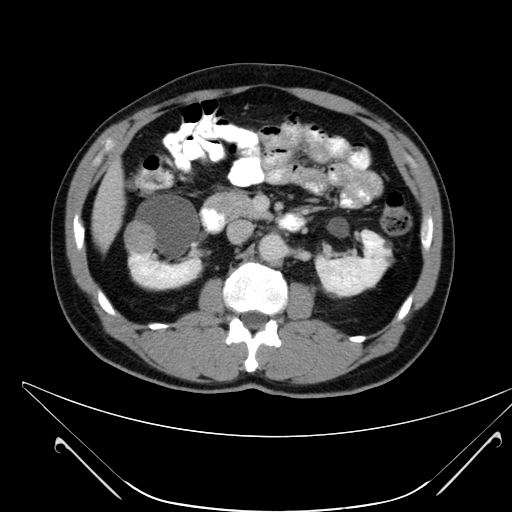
Picture 1: Contrast-enhanced CT (venous phase), axial slice, soft-tissue window (W 350, L 50).
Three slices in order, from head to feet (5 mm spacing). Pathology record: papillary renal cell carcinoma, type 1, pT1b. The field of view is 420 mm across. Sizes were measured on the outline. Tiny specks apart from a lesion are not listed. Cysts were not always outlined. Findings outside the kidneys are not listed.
FINDINGS:
1. Tumor in the middle part of the right kidney: 34 × 25 mm, mean 70 HU.
2. Right kidney.
3. Outer part of the cyst in the middle part of the left kidney (no. 1): 8 × 4 mm.
4. Left kidney: 66 × 53 mm.
5. Cyst in the middle part of the left kidney (no. 2): 9 × 8 mm, averaging 25 HU.
6. A cyst in the middle part of the left kidney (no. 3) is seen (9 mm in long axis).
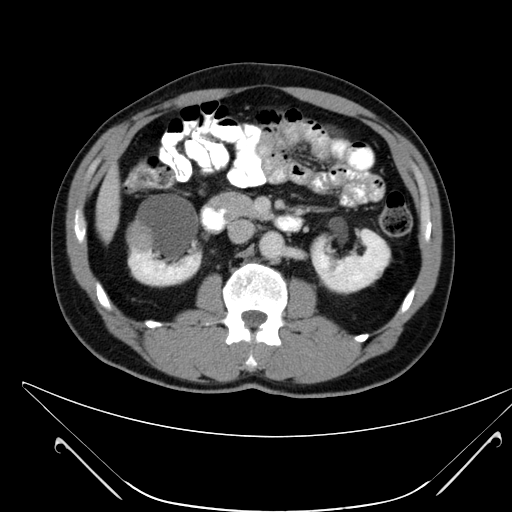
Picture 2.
FINDINGS:
1. The picture shows a tumor in the middle part of the right kidney, 31 mm in long axis, mean 70 HU.
2. Right kidney.
3. The left kidney is seen (67 × 54 mm).
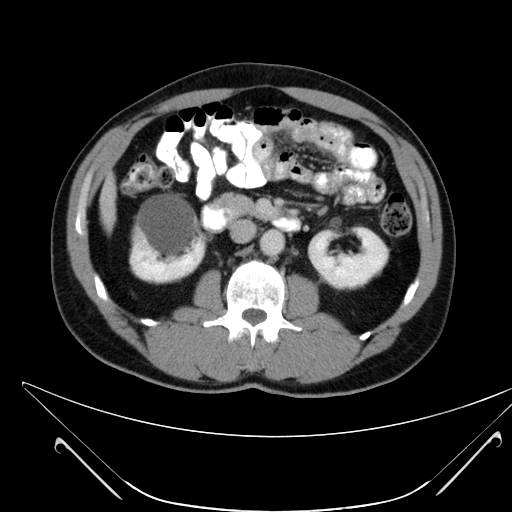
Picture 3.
FINDINGS:
1. Outer part of the tumor in the middle part of the right kidney: 20 × 11 mm.
2. The picture shows the right kidney.
3. The picture shows the left kidney, 68 mm in long axis, about 145 HU.